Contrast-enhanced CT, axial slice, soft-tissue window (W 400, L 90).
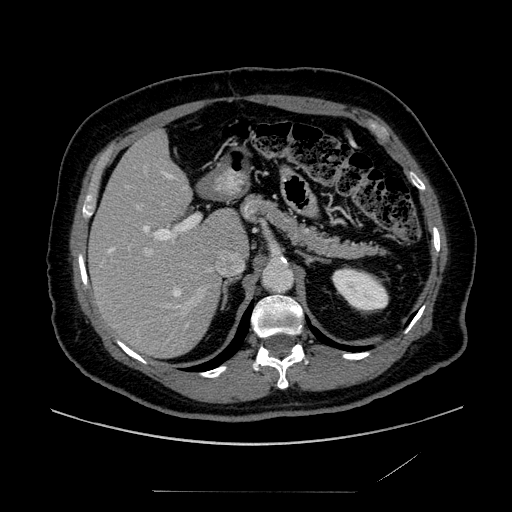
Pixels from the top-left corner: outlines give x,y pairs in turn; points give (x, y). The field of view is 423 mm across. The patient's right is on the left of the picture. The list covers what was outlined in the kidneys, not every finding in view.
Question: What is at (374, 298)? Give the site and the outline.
Answer: Left kidney, 53 mm in long axis, about 180 HU; outline (343,268,351,268,366,271,374,275,388,291,388,304,382,309,371,311,358,310,352,307,334,286,331,278,333,272).